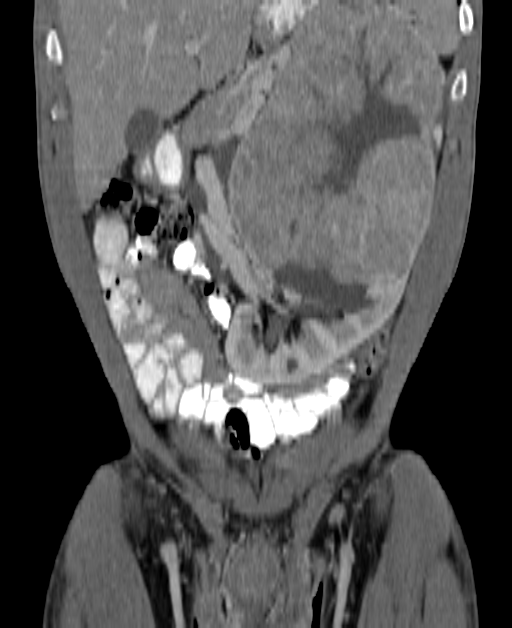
Contrast-enhanced CT, coronal reformat, soft-tissue window.
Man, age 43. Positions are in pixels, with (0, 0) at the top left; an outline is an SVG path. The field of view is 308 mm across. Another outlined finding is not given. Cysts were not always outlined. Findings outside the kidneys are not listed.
- Left renal cyst: 9 × 7 mm; outline M289 359H295L297 361V366L290 373L287 371V361Z
- Left kidney: outline M407 276L404 292L395 312L377 332L330 364L323 372L315 373L300 383H260L236 372L227 362L224 346L234 310L263 284H271L290 293L296 294L308 304H320L334 309L340 318L343 316L341 311L350 295H357L358 302L365 291L363 286L369 280L400 279Z